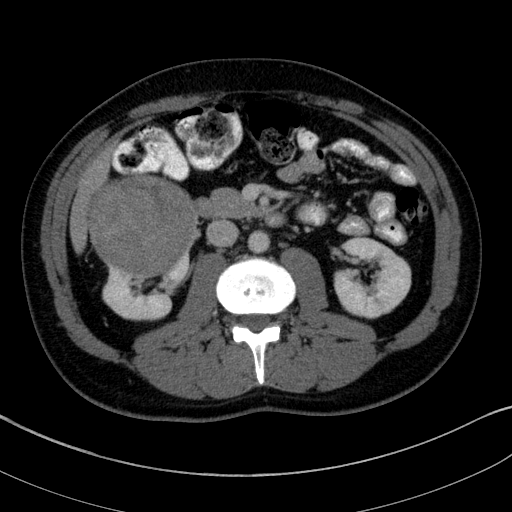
TECHNIQUE: Axial slice of a venous-phase CT, soft-tissue window (W 450, L 110), mean of 3 thin slices.
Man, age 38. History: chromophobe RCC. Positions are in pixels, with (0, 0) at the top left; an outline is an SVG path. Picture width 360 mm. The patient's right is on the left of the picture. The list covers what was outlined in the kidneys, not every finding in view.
FINDINGS:
1. Right renal mass: 8.0 × 7.1 cm, mean 80 HU; outline M138 176L158 177L171 181L188 193L196 215L198 234L169 271L152 276L128 274L106 265L91 241L88 209L95 192L112 180Z.
2. Right kidney: outline M190 247L188 274L172 296V307L164 317L150 321L125 319L114 313L102 300L101 292L108 277L107 266L128 275L155 276L152 278L158 283L160 278L158 275L170 271Z.
3. The left kidney is seen (5.9 cm in long axis, about 165 HU); outline M354 238H368L384 244L402 257L411 271V285L404 299L388 313L378 317L368 318L349 313L341 306L335 290L334 276L339 270H356L358 278L365 285L369 286L374 281L375 273L379 269L373 259L363 260L354 257L351 261L346 260L348 255L342 245Z.